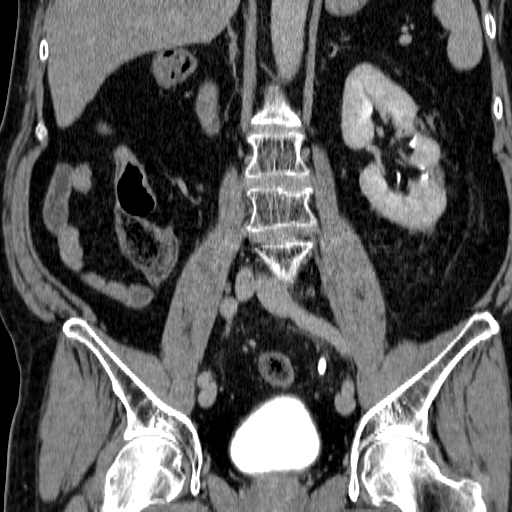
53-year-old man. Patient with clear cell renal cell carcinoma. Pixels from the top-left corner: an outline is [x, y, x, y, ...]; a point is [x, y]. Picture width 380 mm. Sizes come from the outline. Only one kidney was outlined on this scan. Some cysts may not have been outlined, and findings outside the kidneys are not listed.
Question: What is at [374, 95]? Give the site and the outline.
Answer: Left kidney, about 110 HU; outline [363, 62, 378, 68, 411, 97, 417, 108, 411, 121, 412, 128, 420, 134, 433, 138, 440, 148, 441, 158, 431, 167, 428, 176, 444, 186, 446, 205, 429, 231, 410, 231, 378, 214, 361, 190, 360, 172, 373, 160, 374, 154, 362, 148, 354, 150, 346, 144, 342, 133, 341, 114, 345, 81, 356, 65].
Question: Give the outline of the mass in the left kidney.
Answer: Outline [436, 165, 438, 165, 443, 172, 444, 181, 442, 185, 438, 185, 429, 176, 431, 167], 16 × 11 mm, averaging 40 HU.
Delayed-phase CT, coronal reformat, soft-tissue window (W 350, L 50).